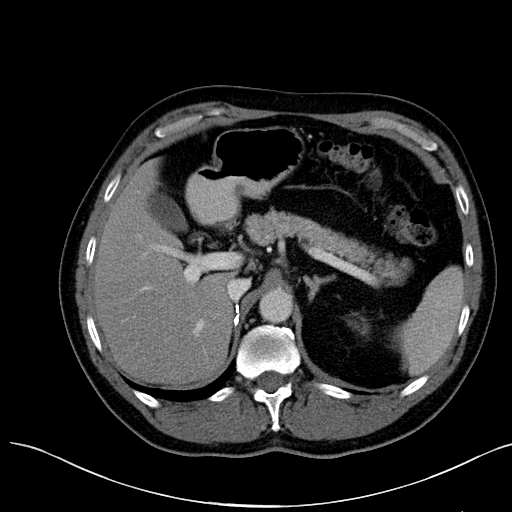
Picture 1: Contrast-enhanced CT, axial slice, soft-tissue window (W 400, L 90).
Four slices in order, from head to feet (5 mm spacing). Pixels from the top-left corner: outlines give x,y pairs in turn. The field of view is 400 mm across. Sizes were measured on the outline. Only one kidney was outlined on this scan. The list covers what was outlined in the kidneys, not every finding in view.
FINDINGS: The picture shows the left kidney, averaging 5 HU; outline (359,318,363,318,370,327,368,333,364,335,361,334,348,324,348,320,355,320,360,323).
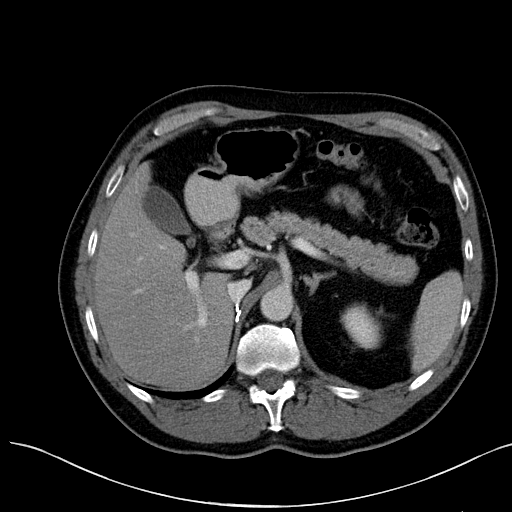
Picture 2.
FINDINGS: Left kidney: 4.0 × 2.6 cm; outline (355,303,364,304,381,326,381,339,377,347,359,347,350,339,341,321,342,314,350,305).
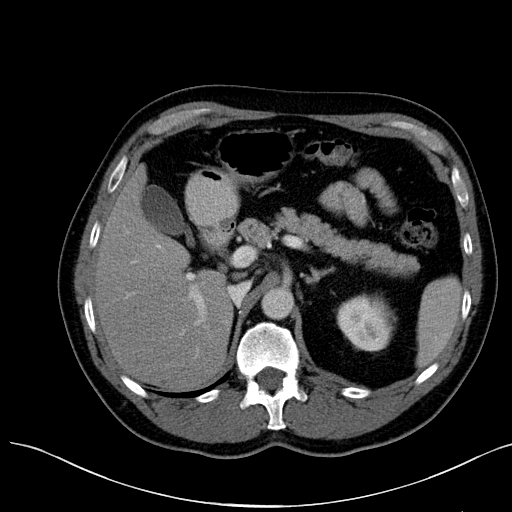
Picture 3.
FINDINGS: The left kidney is seen (5.0 × 4.2 cm); outline (363,294,381,296,394,316,394,329,386,347,366,350,354,347,337,323,337,309,341,303).
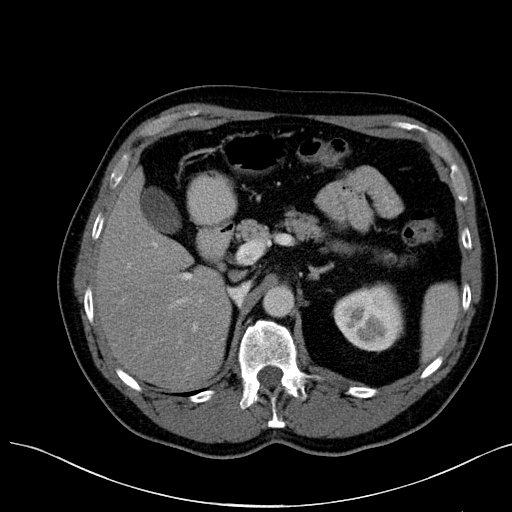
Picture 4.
FINDINGS: The left kidney is seen (5.8 cm in long axis); outline (380,282,388,283,395,289,402,309,402,334,390,347,381,350,368,350,353,345,335,323,333,309,337,300,360,288).